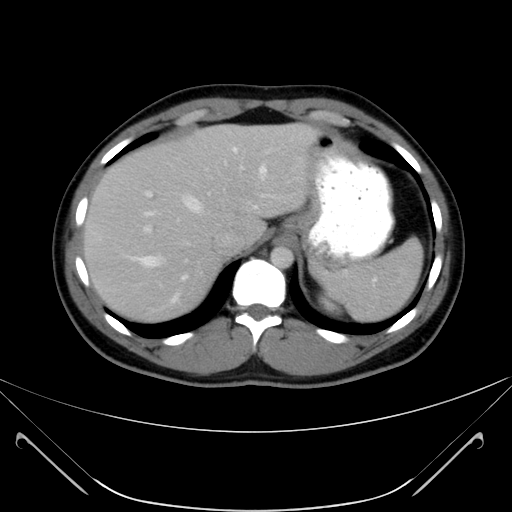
Axial slice of a venous-phase CT, soft-tissue window (W 360, L 60).
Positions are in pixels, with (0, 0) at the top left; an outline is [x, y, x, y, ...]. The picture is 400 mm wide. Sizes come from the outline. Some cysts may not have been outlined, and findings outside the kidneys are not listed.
- Left kidney: 2.2 × 1.1 cm, averaging 65 HU; outline [322, 294, 336, 302, 341, 308, 341, 313, 336, 316, 325, 313, 319, 307, 318, 296]